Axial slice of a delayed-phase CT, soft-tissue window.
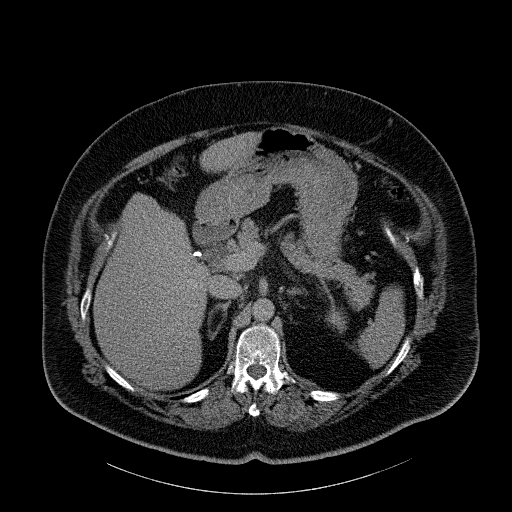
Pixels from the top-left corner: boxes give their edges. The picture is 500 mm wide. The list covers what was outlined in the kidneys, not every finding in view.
FINDINGS: The picture shows the left kidney, 2.7 × 1.8 cm; box (left=326, top=306, right=346, bottom=331).